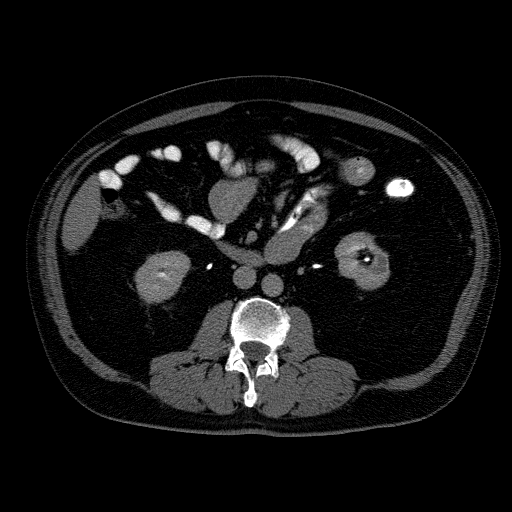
Axial slice of a contrast-enhanced CT (delayed phase), soft-tissue window (W 450, L 110).
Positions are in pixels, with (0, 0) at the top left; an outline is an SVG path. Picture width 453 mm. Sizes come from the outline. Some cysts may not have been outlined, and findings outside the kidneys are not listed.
- Right kidney: 56 mm in long axis; outline M169 251H179L186 254L190 260V266L177 291L162 302H144L137 292L134 278L137 270L148 256Z
- Left kidney: 55 × 41 mm; outline M353 232L369 233L375 244L388 255L389 275L383 285L373 289L361 288L353 279L340 274L335 248L342 237Z
- Region outlined for the tumor in the lower pole of the left kidney: outline M383 255L386 259V271L375 274L371 271L375 258Z
Tissue diagnosis of the tumor in the lower pole of the left kidney: papillary renal cell carcinoma.